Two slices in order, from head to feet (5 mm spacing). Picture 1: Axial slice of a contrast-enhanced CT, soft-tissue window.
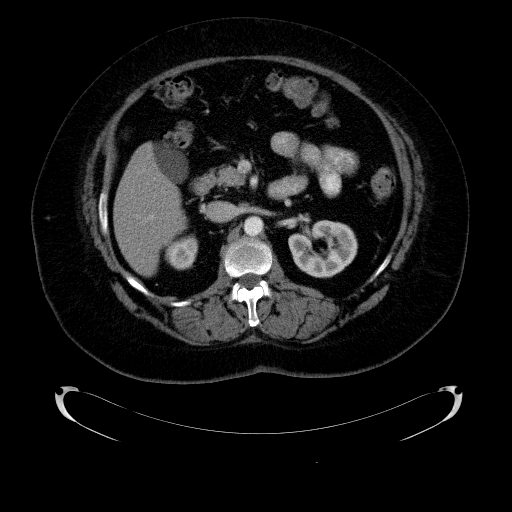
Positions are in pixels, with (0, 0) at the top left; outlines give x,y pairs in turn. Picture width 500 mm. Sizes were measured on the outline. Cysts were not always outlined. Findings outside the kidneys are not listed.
The picture shows the right kidney, 3.8 × 3.1 cm; outline (192,234,197,241,196,255,190,267,185,269,176,269,164,259,164,251,168,244,173,240). The picture shows the left kidney, 6.8 cm in long axis; outline (318,221,345,224,352,230,357,243,351,263,332,276,312,276,297,266,288,244,291,234,301,233,304,227,311,227).
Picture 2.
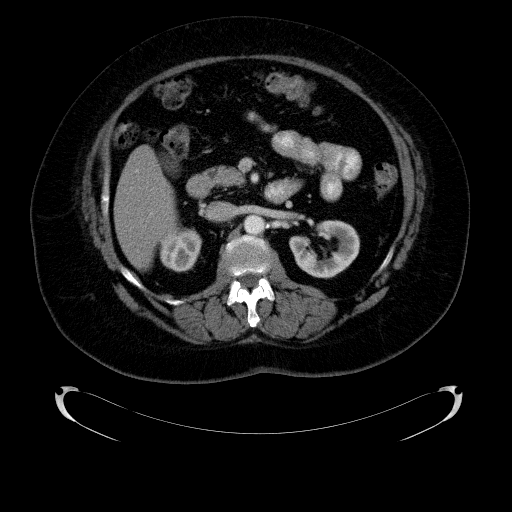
The picture shows the right kidney, 4.7 × 4.1 cm; outline (191,228,196,231,201,240,200,252,193,266,190,269,179,272,164,266,159,255,161,240,175,231). Left kidney: 7.0 × 5.7 cm; outline (329,220,349,224,359,237,359,250,345,269,334,276,319,277,307,273,297,265,290,247,291,237,308,237,310,247,322,260,325,255,330,256,331,250,336,249,338,241,335,236,329,240,317,236,315,226).